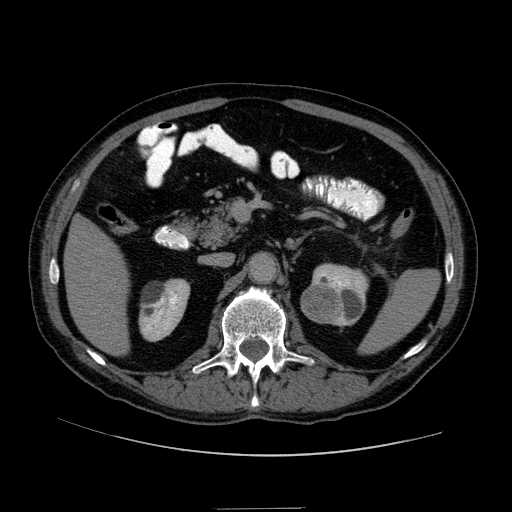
Axial slice of a contrast-enhanced CT, soft-tissue window.
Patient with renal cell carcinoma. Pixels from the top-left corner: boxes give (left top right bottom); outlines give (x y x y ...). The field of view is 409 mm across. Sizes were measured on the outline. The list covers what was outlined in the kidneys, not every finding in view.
The picture shows a right renal cyst (part 1 of 2), 0.8 × 0.6 cm; box (144 308 153 315). A right renal cyst (part 2 of 2) is seen (2.3 × 1.7 cm); outline (152 281 161 282 164 285 164 290 160 300 152 303 141 302 141 293 145 285). The right kidney is seen (5.9 × 3.5 cm); outline (170 278 185 279 190 284 190 294 185 311 175 329 161 340 154 342 147 341 138 327 140 300 144 304 153 304 162 298 165 290 163 282). A left renal mass is seen (5.1 × 3.7 cm); outline (321 277 324 277 328 284 339 290 348 289 360 299 362 308 360 314 347 319 342 312 331 323 319 323 302 313 300 297 308 285 320 283). Left kidney: outline (324 262 361 269 369 278 365 309 359 320 351 325 341 327 331 324 342 313 348 320 360 315 363 307 357 294 349 288 339 290 328 284 325 276 321 277 320 283 311 284 315 266).